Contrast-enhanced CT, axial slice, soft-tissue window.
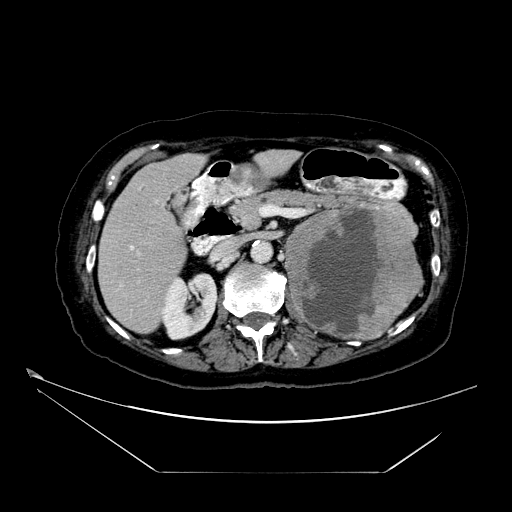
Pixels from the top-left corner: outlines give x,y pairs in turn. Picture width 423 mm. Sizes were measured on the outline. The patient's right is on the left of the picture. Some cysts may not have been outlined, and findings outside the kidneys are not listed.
FINDINGS:
1. The right kidney is seen (6.3 × 4.3 cm); outline (198,273,210,274,216,288,215,306,211,318,203,329,182,339,171,339,163,325,162,317,164,300,169,285,176,278,187,282).
2. The picture shows the region outlined for the mass in the left kidney, outline (359,201,369,201,379,205,381,243,389,259,399,270,412,266,421,276,414,297,379,337,367,340,341,339,312,329,298,319,291,300,290,281,285,267,286,242,295,226,320,212).
IMPRESSION: The mass in the left kidney proved to be clear cell RCC.